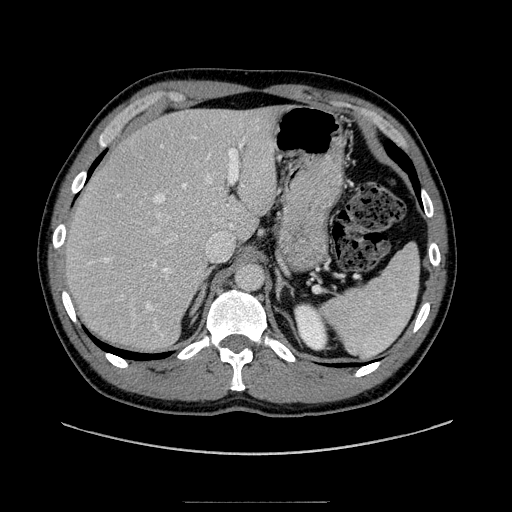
Picture 1: Contrast-enhanced CT, axial slice, soft-tissue window (W 360, L 60).
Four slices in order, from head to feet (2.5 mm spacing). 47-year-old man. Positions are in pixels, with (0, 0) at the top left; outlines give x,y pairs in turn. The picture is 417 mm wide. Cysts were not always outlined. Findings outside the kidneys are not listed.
- Left kidney: 4.2 × 2.3 cm, mean 160 HU; outline (305,303,313,306,323,321,328,339,322,349,312,349,304,343,300,337,294,313,294,309,298,304)
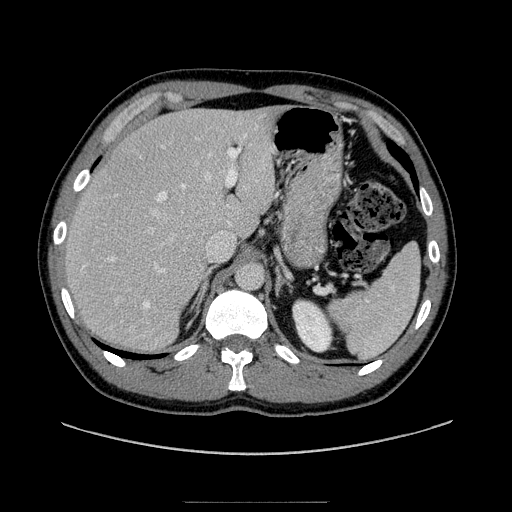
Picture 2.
- Left kidney: 4.9 × 2.9 cm, averaging 160 HU; outline (303,298,312,301,320,306,329,320,333,338,327,350,321,352,313,351,299,338,292,316,292,306,296,299)
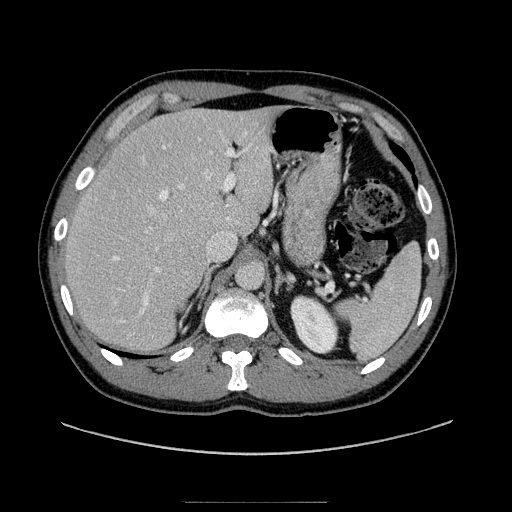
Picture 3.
- Left kidney: 5.3 × 3.3 cm, about 160 HU; outline (294,297,312,297,330,312,338,330,336,343,331,351,323,354,314,352,300,341,290,313)
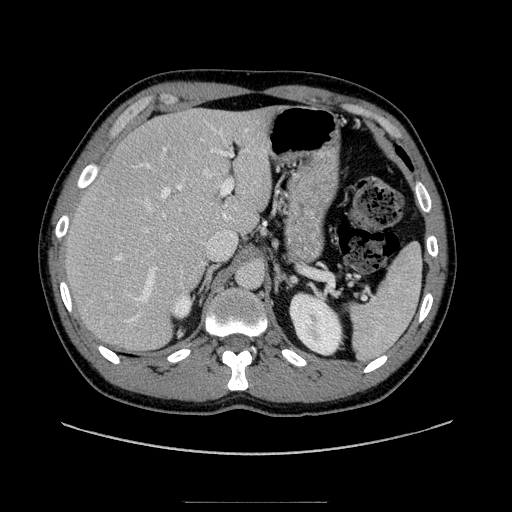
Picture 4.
| Finding | Details | Position |
|---|---|---|
| Right kidney | 2.2 × 1.5 cm, averaging 155 HU | outline (182,295,189,295,192,301,190,312,183,319,175,318,172,314,172,309,175,300) |
| Left kidney | 5.7 cm in long axis, about 165 HU | outline (298,293,319,298,336,313,342,326,343,337,338,348,332,354,312,351,298,338,289,308,291,299) |